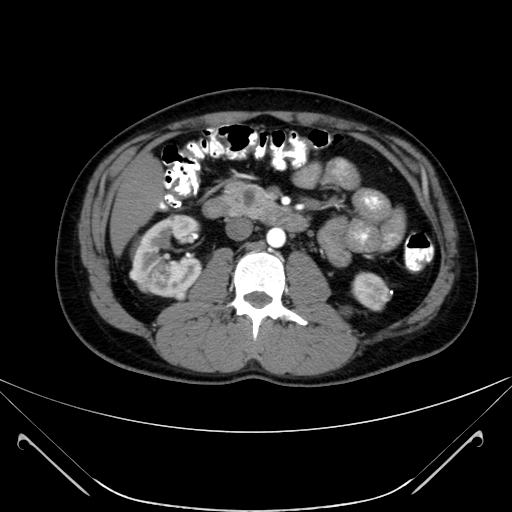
Picture 1: Axial slice of a contrast-enhanced CT (arterial phase), soft-tissue window (W 350, L 50), mean of 3 thin slices.
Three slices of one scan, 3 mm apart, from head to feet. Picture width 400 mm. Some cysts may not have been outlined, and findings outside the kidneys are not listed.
FINDINGS:
1. Outer part of the right renal cyst: 12 × 5 mm.
2. The right kidney (part 1 of 2) is seen (69 × 55 mm).
3. Right kidney (part 2 of 2).
4. The outer part of the left renal cyst is seen (10 × 8 mm).
5. The picture shows the left kidney, 33 mm in long axis.
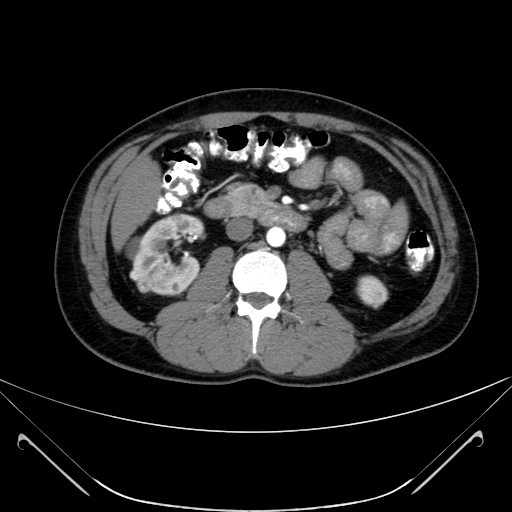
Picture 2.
FINDINGS:
1. Outer part of the right renal cyst: 18 × 11 mm.
2. The picture shows the right kidney, 71 × 55 mm.
3. The picture shows the left kidney, 28 mm in long axis.
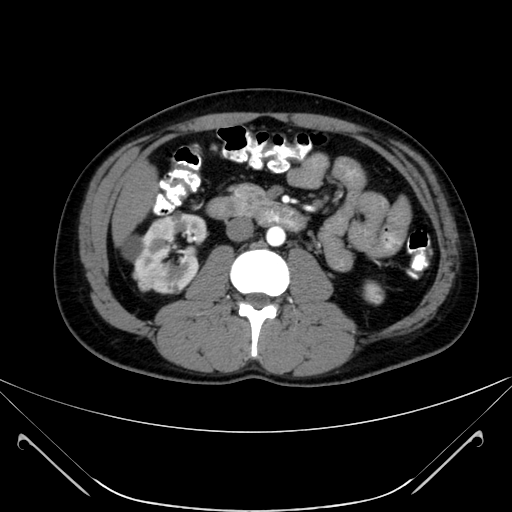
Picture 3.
FINDINGS:
1. The picture shows a right renal cyst, 22 × 18 mm.
2. The right kidney is seen (72 × 53 mm).
3. Left kidney: 20 × 15 mm.